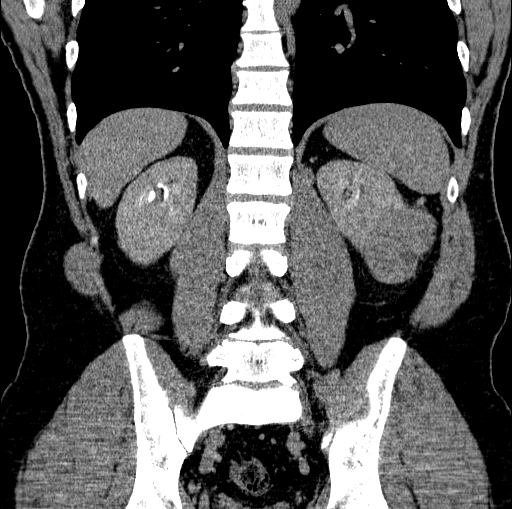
TECHNIQUE: Delayed-phase CT, coronal reformat, soft-tissue window (W 300, L 70).
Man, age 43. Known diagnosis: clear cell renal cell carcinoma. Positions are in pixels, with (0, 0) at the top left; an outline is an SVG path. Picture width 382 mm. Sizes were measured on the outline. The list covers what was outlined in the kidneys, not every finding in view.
FINDINGS:
1. The picture shows the right kidney, 88 mm in long axis, mean 95 HU; outline M173 157H189L195 162L197 171L190 218L175 243L157 259L147 263L134 261L121 247L116 225L123 194L130 183L155 163Z.
2. The left kidney is seen (68 × 58 mm, about 85 HU); outline M337 159L366 163L385 172L403 202L375 213L352 241L338 228L317 184L318 169L327 162Z.
3. A left renal mass is seen (64 × 54 mm, mean 60 HU); outline M403 203L409 208H424L435 220L433 233L434 236L432 243L419 258L414 276L395 283L383 282L376 279L353 242L355 234L366 228L370 219L384 208Z.